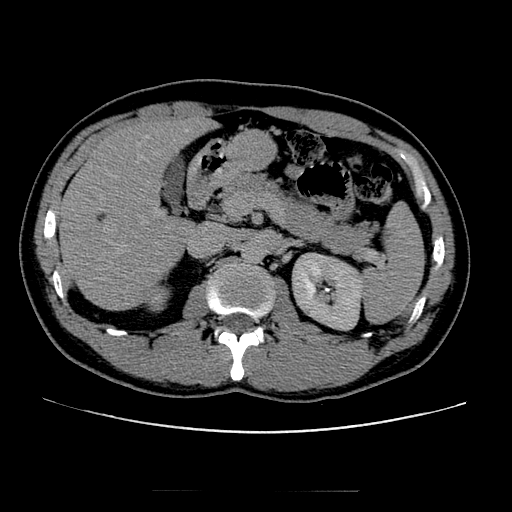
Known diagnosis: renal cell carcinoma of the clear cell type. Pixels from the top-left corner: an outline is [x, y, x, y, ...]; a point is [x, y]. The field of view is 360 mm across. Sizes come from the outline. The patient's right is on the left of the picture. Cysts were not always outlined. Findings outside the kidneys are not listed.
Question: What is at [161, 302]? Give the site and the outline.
Answer: Right kidney, 21 × 14 mm, mean 60 HU; outline [161, 286, 169, 288, 170, 295, 164, 309, 158, 311, 152, 311, 148, 309, 146, 303, 151, 293].
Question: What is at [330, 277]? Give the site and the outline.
Answer: Left kidney, 64 mm in long axis, mean 100 HU; outline [311, 252, 331, 256, 348, 263, 358, 271, 362, 279, 358, 319, 352, 329, 346, 331, 333, 329, 305, 315, 296, 304, 292, 291, 291, 275, 295, 260, 300, 255].
Delayed-phase CT, axial slice, soft-tissue window (W 300, L 70).